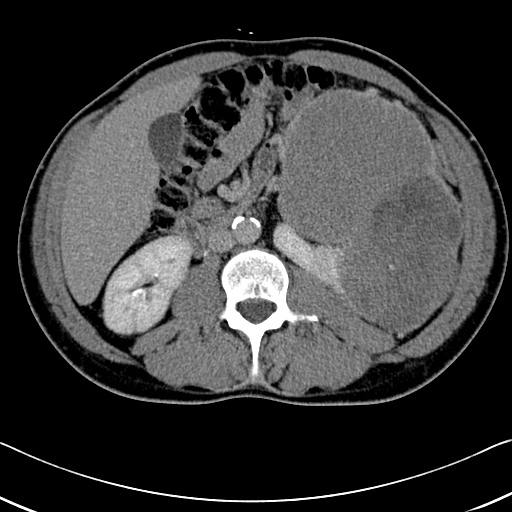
Delayed-phase CT, axial slice, soft-tissue window (W 300, L 70).
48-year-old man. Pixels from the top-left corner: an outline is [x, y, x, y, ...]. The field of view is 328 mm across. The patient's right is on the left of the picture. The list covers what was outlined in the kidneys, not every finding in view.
The picture shows the right kidney, 7.7 × 4.4 cm, averaging 130 HU; outline [177, 235, 189, 241, 192, 253, 189, 268, 162, 319, 142, 333, 129, 335, 115, 333, 105, 327, 102, 314, 104, 291, 119, 263, 159, 236]. Left kidney: mean 125 HU; outline [283, 222, 300, 238, 333, 250, 333, 277, 331, 281, 320, 280, 275, 246, 274, 233, 277, 225]. A tumor in the left kidney is seen (16.5 cm in long axis, averaging 50 HU); outline [325, 90, 374, 90, 416, 113, 439, 153, 440, 175, 459, 200, 464, 230, 457, 252, 458, 271, 450, 295, 420, 326, 405, 334, 380, 327, 348, 307, 328, 285, 334, 278, 333, 250, 296, 234, 284, 223, 277, 205, 281, 174, 280, 147, 284, 131, 301, 105].
Tissue diagnosis of the tumor in the left kidney: papillary renal cell carcinoma.